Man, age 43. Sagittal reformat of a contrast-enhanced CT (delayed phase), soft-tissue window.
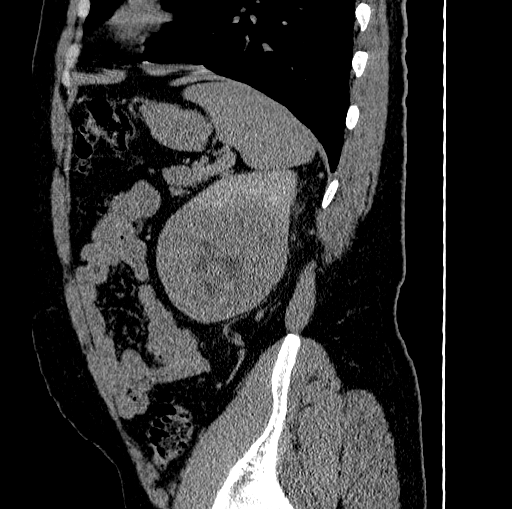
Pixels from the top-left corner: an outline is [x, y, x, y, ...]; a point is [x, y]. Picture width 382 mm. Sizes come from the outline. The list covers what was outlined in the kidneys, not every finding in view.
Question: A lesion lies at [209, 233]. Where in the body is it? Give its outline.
Answer: Tumor in the left kidney, 10.7 × 9.4 cm; outline [245, 194, 263, 199, 273, 205, 289, 222, 287, 247, 289, 253, 282, 276, 261, 303, 247, 312, 208, 323, 191, 319, 169, 299, 158, 273, 156, 251, 159, 235, 171, 214, 192, 198, 223, 198].
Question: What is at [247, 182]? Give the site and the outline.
Answer: Left kidney; outline [288, 169, 293, 170, 297, 176, 296, 197, 289, 221, 273, 205, 252, 194, 195, 197, 227, 174].
Tissue diagnosis of the tumor in the left kidney: renal cell carcinoma of the clear cell type.